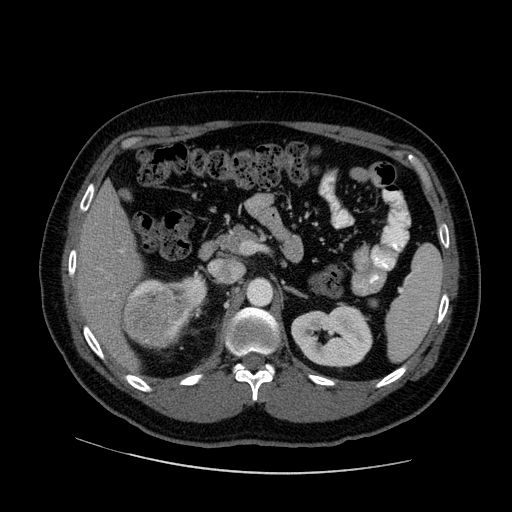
Axial slice of a contrast-enhanced CT, soft-tissue window (W 450, L 110).
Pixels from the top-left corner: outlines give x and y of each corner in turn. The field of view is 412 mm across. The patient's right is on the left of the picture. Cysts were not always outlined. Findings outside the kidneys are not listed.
[{"finding": "region outlined for the tumor in the right kidney", "outline": "<outline>167 288 178 296 184 307 179 336 169 347 146 348 131 340 124 331 124 309 136 296</outline>"}, {"finding": "right kidney", "outline": "<outline>198 274 204 279 207 286 207 293 201 305 180 331 185 307 178 296 169 289 162 287 157 291 144 292 127 301 131 290 139 282 151 278 171 282</outline>"}, {"finding": "left kidney", "details": "6.7 × 5.0 cm", "outline": "<outline>341 306 359 309 369 328 372 342 363 360 358 363 332 366 315 363 296 344 291 333 291 325 295 318 310 311 318 310 328 314</outline>"}]